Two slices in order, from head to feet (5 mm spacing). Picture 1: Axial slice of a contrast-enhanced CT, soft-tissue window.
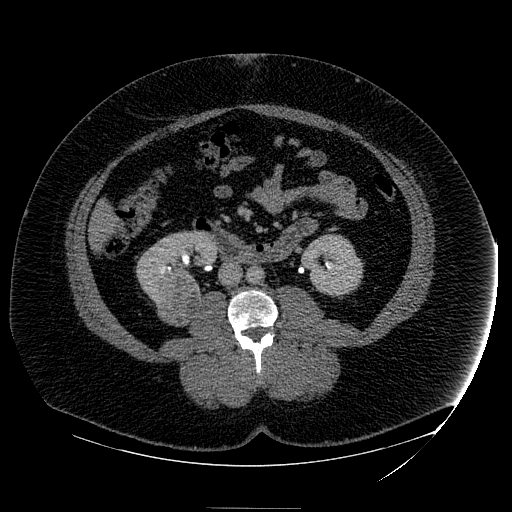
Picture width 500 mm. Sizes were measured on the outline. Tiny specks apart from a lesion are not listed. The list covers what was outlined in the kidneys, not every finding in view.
- Right kidney
- Right renal mass: 5.8 × 4.7 cm
- Left kidney: 6.6 × 5.8 cm
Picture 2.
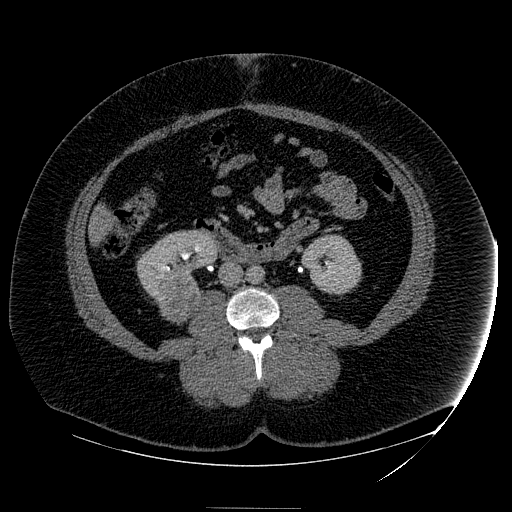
- Right kidney
- Right renal mass: 5.7 × 4.5 cm
- Left kidney: 6.3 × 5.6 cm
The right renal mass proved to be renal cell carcinoma of the clear cell type.